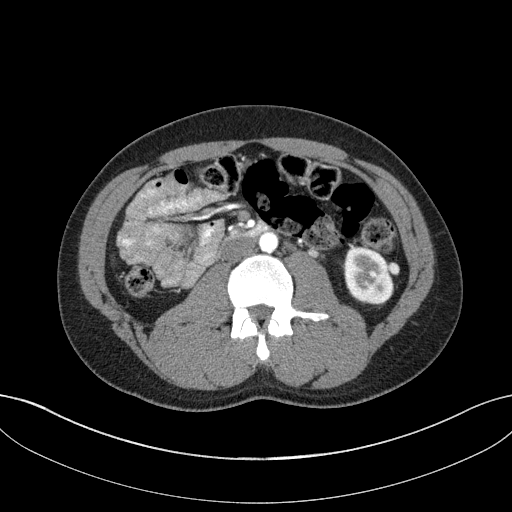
Picture 1: Contrast-enhanced CT (arterial phase), axial slice, soft-tissue window (W 400, L 40).
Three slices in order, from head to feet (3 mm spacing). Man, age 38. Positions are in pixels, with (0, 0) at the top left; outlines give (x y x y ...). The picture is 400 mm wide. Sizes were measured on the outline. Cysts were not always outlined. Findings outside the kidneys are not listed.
The picture shows the left kidney, 5.0 × 3.8 cm; outline (360 247 378 252 384 257 393 283 393 291 389 299 381 303 371 303 355 299 349 293 344 271 349 249).
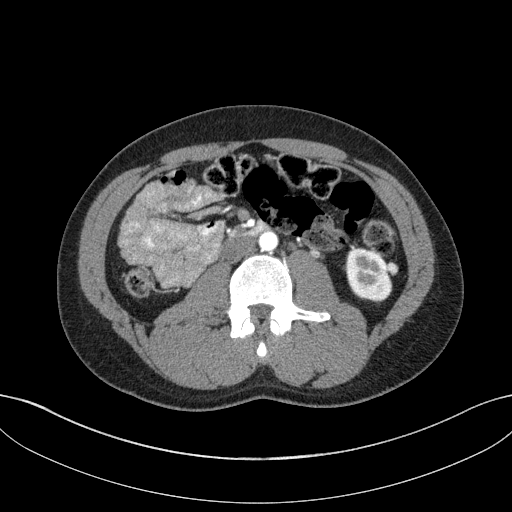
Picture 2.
The left kidney is seen (4.7 × 3.5 cm); outline (361 248 380 253 386 263 392 285 386 299 376 301 354 295 349 286 346 272 349 251).
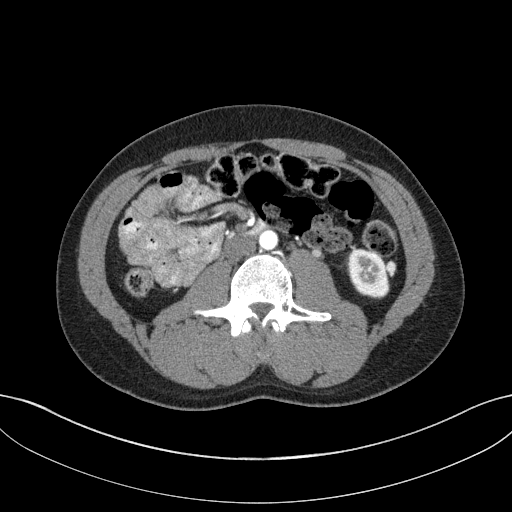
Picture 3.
Left kidney: 4.4 × 3.1 cm; outline (360 249 379 254 385 264 389 285 388 292 383 297 374 298 363 295 356 290 349 277 348 262 350 252).